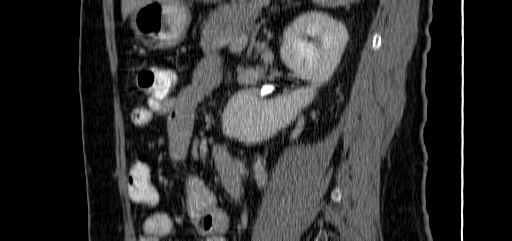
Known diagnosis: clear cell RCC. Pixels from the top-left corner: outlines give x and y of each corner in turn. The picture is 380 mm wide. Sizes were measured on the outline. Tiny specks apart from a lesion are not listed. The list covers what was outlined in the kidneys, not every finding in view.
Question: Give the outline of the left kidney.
Answer: <outline>318 10 326 12 346 25 349 40 338 68 326 84 320 87 313 100 299 112 291 125 269 139 253 145 246 145 223 134 221 126 222 111 228 98 240 89 259 89 264 93 272 91 272 94 275 95 283 89 288 88 290 85 296 84 290 80 288 75 289 71 280 57 281 36 284 29 303 12</outline>.
Delayed-phase CT, sagittal reformat, soft-tissue window (W 450, L 110).